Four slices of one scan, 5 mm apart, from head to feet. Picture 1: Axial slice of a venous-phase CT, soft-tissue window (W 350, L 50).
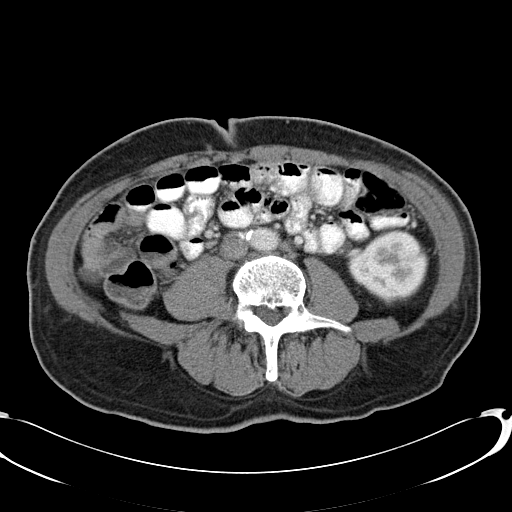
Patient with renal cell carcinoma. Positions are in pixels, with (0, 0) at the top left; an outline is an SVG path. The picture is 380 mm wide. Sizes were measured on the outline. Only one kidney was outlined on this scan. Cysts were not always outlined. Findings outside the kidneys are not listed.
FINDINGS: The picture shows the left kidney, 5.9 × 5.2 cm, mean 135 HU; outline M390 231H402L416 238L425 255V273L413 294L386 302L355 281L348 263L352 251L366 247L376 236Z.
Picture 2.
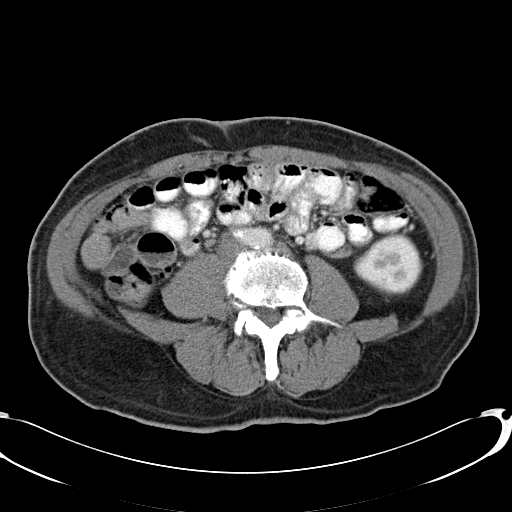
FINDINGS: The left kidney is seen (5.0 cm in long axis, averaging 140 HU); outline M391 235H402L410 239L421 265L414 284L401 293H388L360 278L354 267L356 260L378 240Z.
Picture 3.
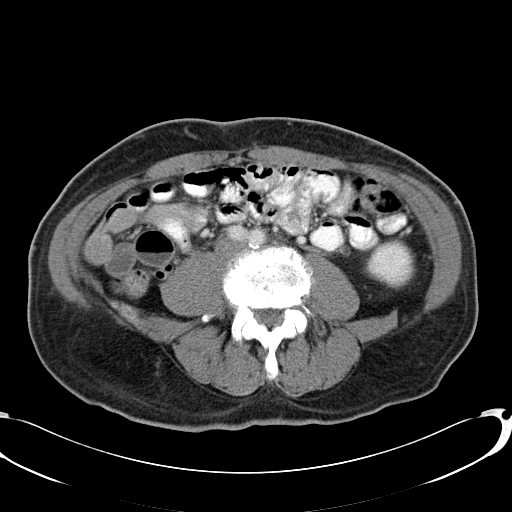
FINDINGS: The picture shows the left kidney, 3.7 cm in long axis; outline M389 240H397L403 243L410 249L413 258L414 271L412 277L407 284L398 288L384 284L371 277L366 272L367 262L373 251Z.
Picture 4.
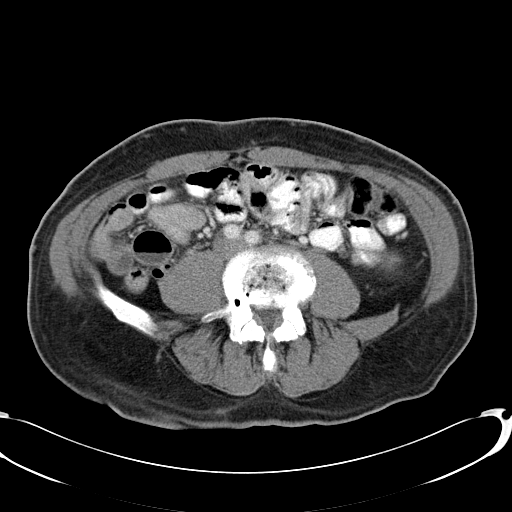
FINDINGS: The left kidney is seen (1.2 cm in long axis, mean 35 HU); outline M392 255L397 256L399 260L391 269L386 268L385 265L388 257Z.